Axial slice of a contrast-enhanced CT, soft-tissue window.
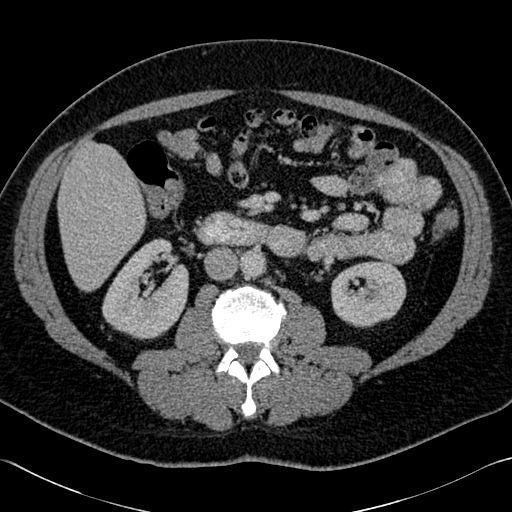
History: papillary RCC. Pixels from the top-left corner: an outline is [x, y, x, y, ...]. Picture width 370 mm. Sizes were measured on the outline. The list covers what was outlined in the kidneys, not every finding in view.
- Right kidney: 74 × 55 mm; outline [161, 239, 170, 243, 170, 253, 177, 263, 187, 270, 187, 297, 179, 317, 166, 331, 154, 337, 141, 338, 114, 328, 105, 319, 102, 308, 109, 287, 130, 257, 144, 245]
- Left kidney: 56 mm in long axis; outline [366, 262, 390, 264, 400, 272, 406, 291, 401, 306, 393, 316, 371, 326, 362, 327, 350, 324, 337, 316, 332, 305, 331, 287, 338, 273]